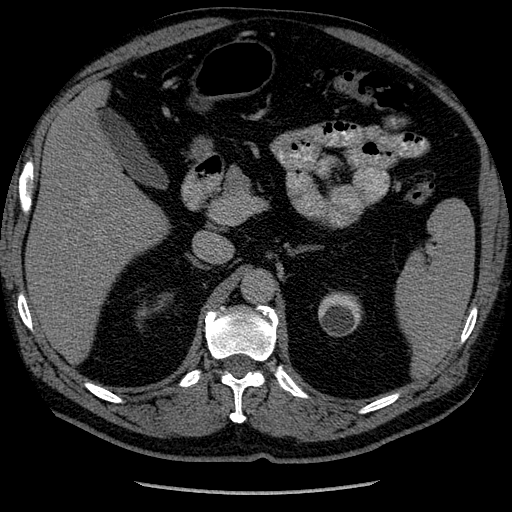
TECHNIQUE: Contrast-enhanced CT (delayed phase), axial slice, soft-tissue window.
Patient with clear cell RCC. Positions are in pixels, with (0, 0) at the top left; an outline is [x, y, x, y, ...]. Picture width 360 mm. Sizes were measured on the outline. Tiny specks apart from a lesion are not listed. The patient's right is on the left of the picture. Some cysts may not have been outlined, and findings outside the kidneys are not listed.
FINDINGS:
1. The picture shows the right kidney, outline [165, 292, 172, 293, 171, 300, 163, 306, 162, 309, 158, 311, 151, 311, 147, 317, 141, 320, 135, 318, 136, 311, 142, 303, 145, 302, 147, 307, 151, 308, 157, 302, 159, 294].
2. The picture shows a cyst in the upper pole of the left kidney, 25 mm in long axis; outline [337, 304, 350, 307, 354, 319, 354, 324, 351, 331, 347, 334, 338, 336, 326, 333, 320, 322, 320, 319, 326, 308].
3. Left kidney: outline [332, 291, 341, 291, 354, 295, 361, 305, 361, 320, 355, 330, 350, 333, 355, 324, 355, 319, 350, 307, 338, 303, 332, 304, 326, 308, 319, 320, 318, 318, 318, 308, 321, 300, 325, 294].